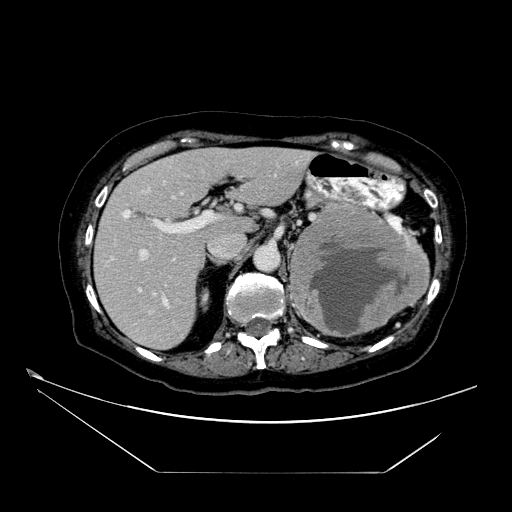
Picture 1: Contrast-enhanced CT, axial slice, soft-tissue window.
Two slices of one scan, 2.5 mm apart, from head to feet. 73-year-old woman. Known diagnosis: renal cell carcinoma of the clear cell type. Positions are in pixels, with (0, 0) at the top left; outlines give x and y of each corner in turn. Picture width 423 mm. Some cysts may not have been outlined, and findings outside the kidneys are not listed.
FINDINGS:
1. The picture shows the right kidney, 1.9 cm in long axis; <outline>205 288 209 292 209 301 207 310 203 310 200 304 200 296 202 290</outline>.
2. Region outlined for the mass in the left kidney: <outline>327 202 356 204 378 215 384 231 385 248 405 271 405 280 413 294 413 300 384 325 349 337 322 334 302 319 291 303 289 264 301 232 313 221</outline>.
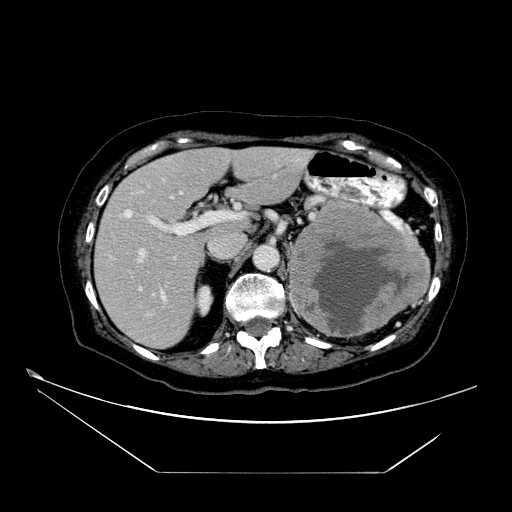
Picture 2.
FINDINGS:
1. The right kidney is seen (2.7 × 1.5 cm); <outline>208 285 211 288 213 299 208 312 204 316 201 316 196 307 196 293 199 286</outline>.
2. The region outlined for the mass in the left kidney is seen; <outline>331 200 358 203 377 214 385 248 391 261 408 274 416 295 408 306 378 329 349 338 327 336 296 313 289 298 288 262 294 242 320 207</outline>.